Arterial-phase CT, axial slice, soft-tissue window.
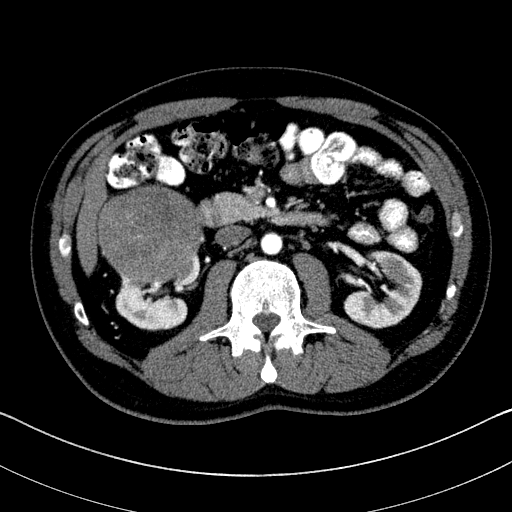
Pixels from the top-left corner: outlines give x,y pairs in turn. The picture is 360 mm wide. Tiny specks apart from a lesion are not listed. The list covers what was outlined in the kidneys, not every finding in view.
FINDINGS:
1. Tumor in the right kidney: 7.6 × 7.1 cm; outline (158,184,190,200,201,216,203,240,185,273,164,282,143,283,119,275,102,255,98,220,101,208,111,197).
2. The right kidney (part 1 of 2) is seen (5.5 × 3.6 cm); outline (120,276,142,284,164,283,162,286,170,294,186,303,185,319,172,327,156,330,142,329,118,314,115,303,122,283).
3. Right kidney (part 2 of 2): outline (196,255,199,263,199,271,193,288,183,292,176,292,174,290,172,279,185,273,191,266,193,259).
4. The picture shows the left kidney, outline (375,251,384,251,410,262,419,273,421,285,417,301,409,313,396,323,375,327,350,318,344,303,349,294,360,290,371,292,374,299,380,301,386,290,394,288,394,283,386,277,379,263,369,256).
IMPRESSION: Tissue diagnosis of the tumor in the right kidney: chromophobe RCC.